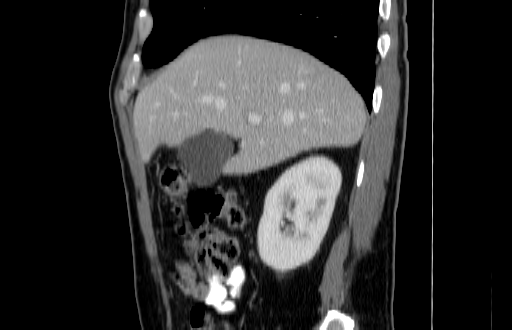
TECHNIQUE: Sagittal reformat of a contrast-enhanced CT, soft-tissue window (W 400, L 90).
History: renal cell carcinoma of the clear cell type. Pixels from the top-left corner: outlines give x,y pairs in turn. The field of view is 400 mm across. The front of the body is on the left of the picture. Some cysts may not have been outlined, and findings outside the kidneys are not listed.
FINDINGS: The right kidney is seen (98 × 55 mm); outline (306,157,327,157,339,167,342,177,341,188,322,242,313,259,305,265,289,271,276,271,262,261,257,246,258,224,265,196,278,176,288,167).